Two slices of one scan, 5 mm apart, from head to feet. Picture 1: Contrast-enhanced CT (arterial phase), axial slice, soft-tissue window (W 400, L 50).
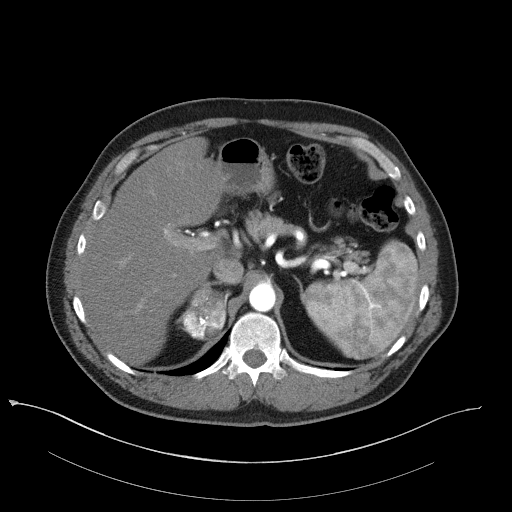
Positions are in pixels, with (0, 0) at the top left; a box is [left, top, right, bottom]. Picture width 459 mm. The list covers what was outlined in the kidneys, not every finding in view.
- Right renal mass: 5.0 × 4.0 cm, mean 95 HU; box [179, 286, 226, 340]
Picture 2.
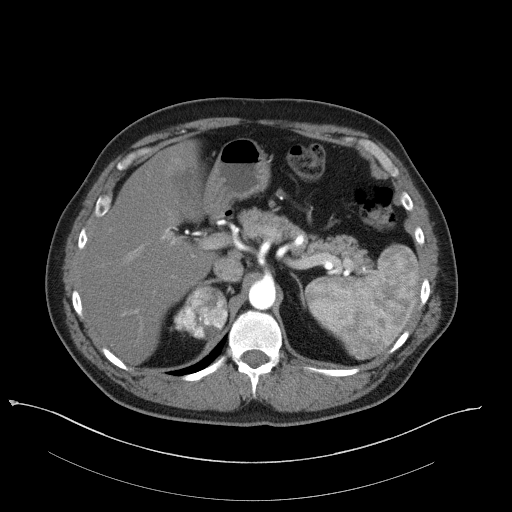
- Right renal mass: 5.4 cm in long axis, averaging 100 HU; box [173, 285, 227, 340]
The right renal mass proved to be clear cell renal cell carcinoma.